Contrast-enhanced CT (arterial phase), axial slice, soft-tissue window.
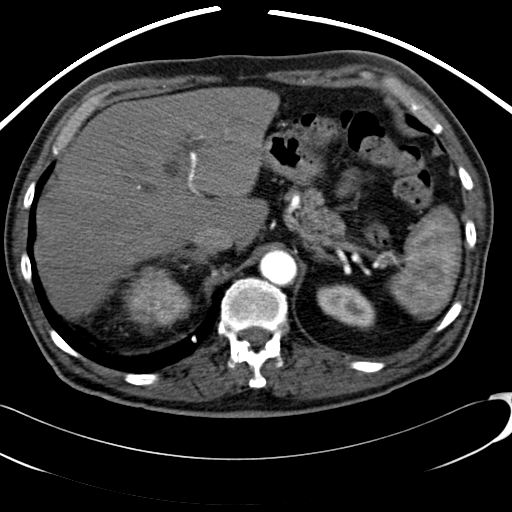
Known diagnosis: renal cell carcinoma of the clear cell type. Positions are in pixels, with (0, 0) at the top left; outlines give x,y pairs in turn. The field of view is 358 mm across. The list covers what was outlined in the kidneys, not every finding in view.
| Finding | Details | Position |
|---|---|---|
| Edge of the tumor in the right kidney | 49 mm in long axis | outline (143,267,163,268,189,295,191,305,185,318,165,326,147,327,131,320,122,297,123,291) |
| Left kidney | 47 × 27 mm | outline (335,284,354,286,373,307,373,325,360,328,332,318,317,303,317,290,321,286) |